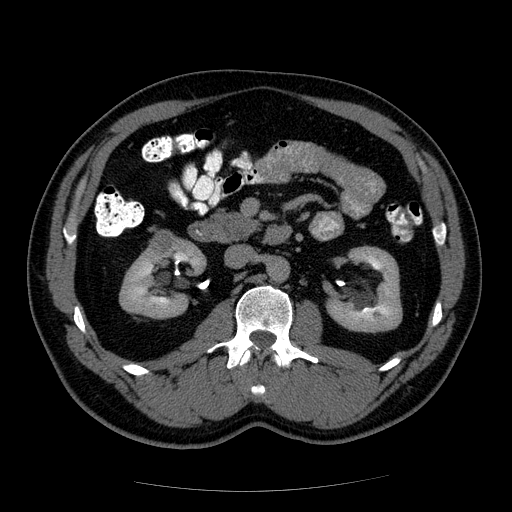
Picture 1: Axial slice of a delayed-phase CT, soft-tissue window (W 450, L 110).
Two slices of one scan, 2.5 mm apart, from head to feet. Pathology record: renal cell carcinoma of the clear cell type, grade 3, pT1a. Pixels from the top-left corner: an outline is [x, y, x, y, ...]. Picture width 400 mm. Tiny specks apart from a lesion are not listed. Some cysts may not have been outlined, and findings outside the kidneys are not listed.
- Right renal mass: 25 mm in long axis, mean 75 HU; outline [157, 229, 168, 229, 176, 236, 176, 251, 169, 255, 156, 257, 148, 250, 149, 240]
- Right kidney: outline [178, 237, 190, 241, 204, 253, 206, 263, 200, 275, 186, 275, 185, 269, 188, 265, 179, 265, 181, 276, 190, 283, 188, 287, 181, 288, 174, 286, 173, 273, 175, 266, 171, 260, 166, 267, 159, 268, 154, 274, 156, 276, 165, 271, 168, 272, 169, 282, 164, 287, 184, 293, 190, 298, 186, 309, 181, 315, 155, 319, 129, 313, 120, 306, 119, 292, 126, 271, 146, 248, 156, 258, 169, 256, 176, 251]
- Left kidney: 71 × 66 mm; outline [376, 247, 389, 252, 395, 259, 402, 310, 401, 320, 396, 327, 375, 332, 350, 330, 336, 323, 327, 312, 325, 303, 333, 290, 343, 293, 339, 285, 341, 279, 348, 283, 346, 286, 359, 294, 366, 289, 355, 280, 365, 279, 373, 294, 382, 279, 379, 274, 361, 264, 347, 261, 348, 252, 353, 248]
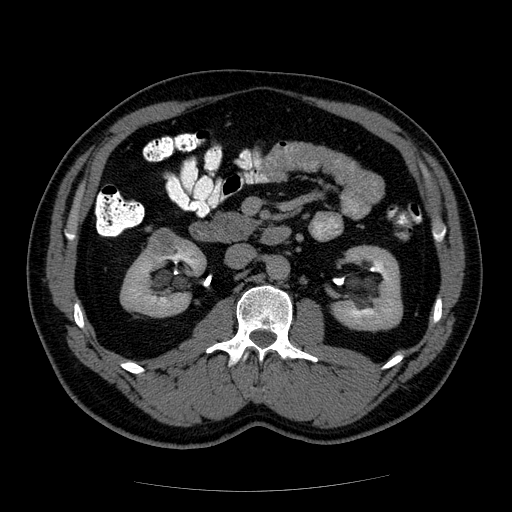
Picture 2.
- Right renal mass: 26 × 24 mm, mean 80 HU; outline [158, 228, 169, 228, 177, 237, 177, 251, 172, 255, 161, 258, 153, 257, 147, 249, 148, 238]
- Right kidney: 76 × 58 mm; outline [178, 236, 192, 242, 203, 252, 206, 261, 204, 272, 197, 277, 188, 277, 190, 285, 186, 289, 191, 293, 191, 299, 184, 311, 176, 315, 156, 318, 130, 312, 122, 307, 119, 295, 124, 277, 133, 260, 146, 248, 154, 257, 167, 258, 177, 251]
- Left kidney: 71 mm in long axis; outline [361, 245, 376, 246, 391, 252, 396, 258, 400, 276, 402, 314, 396, 326, 374, 331, 351, 329, 330, 313, 329, 305, 336, 300, 332, 296, 334, 292, 343, 295, 350, 292, 361, 298, 369, 294, 360, 284, 352, 289, 345, 284, 340, 285, 342, 276, 350, 274, 362, 280, 370, 277, 375, 285, 382, 279, 379, 274, 365, 267, 345, 263, 345, 252, 350, 248]